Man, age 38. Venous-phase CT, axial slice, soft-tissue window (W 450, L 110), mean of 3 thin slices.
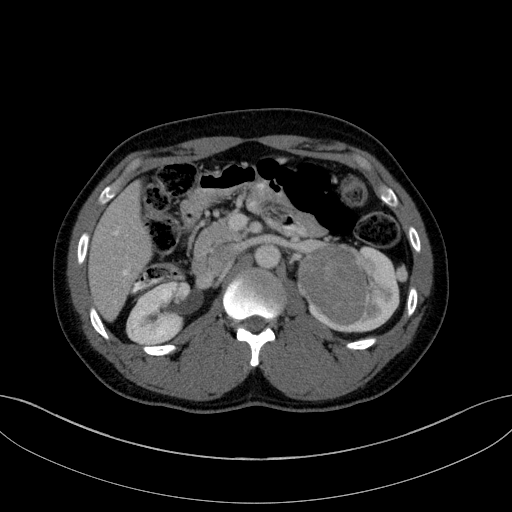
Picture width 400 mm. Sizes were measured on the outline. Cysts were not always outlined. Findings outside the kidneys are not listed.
- Right kidney: 61 mm in long axis
- Mass in the left kidney: 65 × 53 mm, about 85 HU
- Left kidney: averaging 160 HU
Tissue diagnosis of the mass in the left kidney: chromophobe RCC.